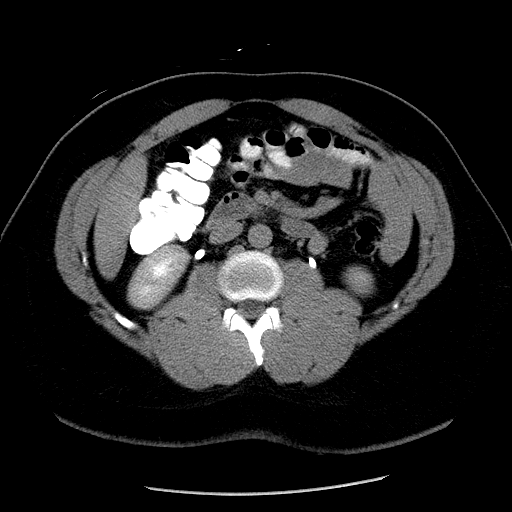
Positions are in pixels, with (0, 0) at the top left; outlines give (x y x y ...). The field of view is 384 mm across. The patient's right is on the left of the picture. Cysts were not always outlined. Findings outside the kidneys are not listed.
FINDINGS:
1. The picture shows the right kidney, 59 mm in long axis; outline (170 244 184 247 190 256 189 262 166 300 149 310 140 310 129 305 126 298 127 286 139 261).
2. The left kidney is seen (29 mm in long axis, about 55 HU); outline (355 264 366 266 374 278 375 289 374 293 369 296 361 297 348 291 341 277 342 272 347 266).
Axial slice of a delayed-phase CT, soft-tissue window (W 300, L 70).